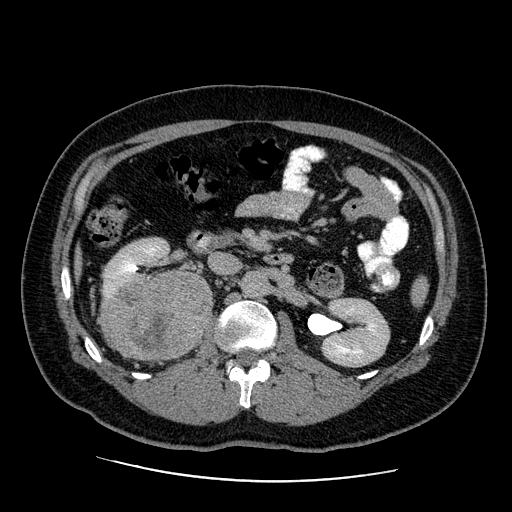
Picture 1: Delayed-phase CT, axial slice, soft-tissue window (W 360, L 60).
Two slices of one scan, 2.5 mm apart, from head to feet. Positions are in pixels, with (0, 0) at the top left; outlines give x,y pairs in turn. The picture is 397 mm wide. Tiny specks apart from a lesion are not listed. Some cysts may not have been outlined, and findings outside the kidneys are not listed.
| Finding | Details | Position |
|---|---|---|
| Right kidney | – | outline (151,236,161,237,168,243,171,251,176,252,185,264,186,270,175,268,181,264,176,262,163,266,167,270,148,276,131,276,119,281,111,292,102,298,101,275,104,265,121,247,134,240) |
| Region outlined for the tumor in the right kidney | – | outline (178,269,195,273,207,281,214,302,211,319,197,345,187,354,176,359,143,361,124,358,105,342,97,319,102,298,111,292,120,281,131,276,148,277,156,273) |
| Left kidney | 5.8 cm in long axis, mean 145 HU | outline (363,299,382,314,388,325,390,337,380,358,367,365,353,368,336,364,324,356,321,345,329,323,328,306,334,300) |
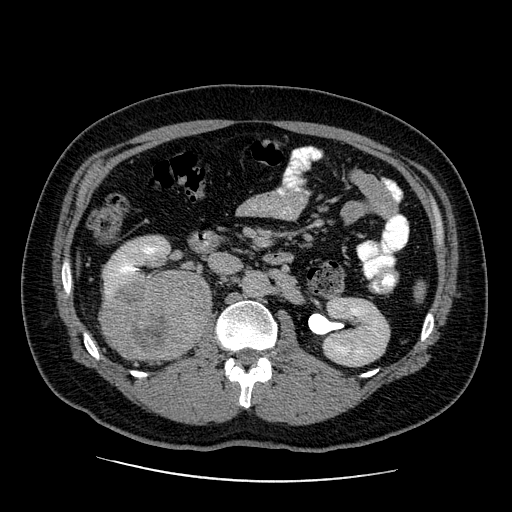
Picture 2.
| Finding | Details | Position |
|---|---|---|
| Right kidney (part 1 of 2) | – | outline (160,234,168,241,172,250,180,257,178,260,167,262,163,266,165,270,146,277,133,274,119,280,103,298,103,266,111,253,126,241,138,236) |
| Right kidney (part 2 of 2) | – | outline (180,263,183,263,187,270,172,269,179,266) |
| Region outlined for the tumor in the right kidney | – | outline (167,270,189,271,201,276,210,290,211,312,200,338,185,354,164,361,129,360,105,341,98,318,104,297,118,281,133,275,146,277) |
| Left kidney | 5.9 cm in long axis, about 130 HU | outline (337,297,361,298,370,301,382,314,389,325,390,335,384,352,377,359,363,366,350,367,325,356,322,345,329,324,326,306,329,300) |
The tumor in the right kidney proved to be renal cell carcinoma of the clear cell type.